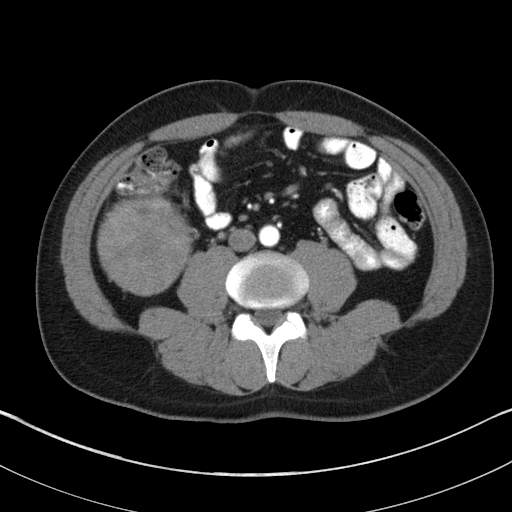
Picture 1: Contrast-enhanced CT (arterial phase), axial slice, soft-tissue window (W 400, L 50).
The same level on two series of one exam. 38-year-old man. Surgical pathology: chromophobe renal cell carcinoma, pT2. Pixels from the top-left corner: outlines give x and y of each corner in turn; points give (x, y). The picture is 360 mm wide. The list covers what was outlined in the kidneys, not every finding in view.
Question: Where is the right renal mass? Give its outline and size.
Answer: <outline>160 196 178 208 191 228 191 251 185 267 169 286 156 293 136 294 123 290 103 270 97 249 98 232 104 216 115 204 122 200</outline>, 7.2 × 6.7 cm, mean 55 HU.
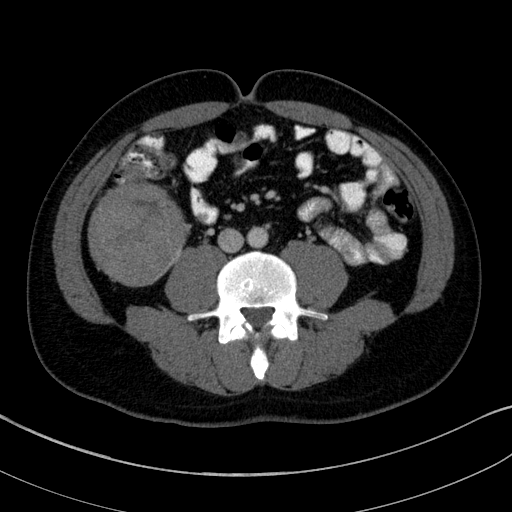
Picture 2: Venous-phase CT, axial slice, soft-tissue window (W 450, L 110), mean of 3 thin slices.
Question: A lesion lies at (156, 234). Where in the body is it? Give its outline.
Answer: Right renal mass, 7.5 × 6.8 cm, mean 75 HU; <outline>147 182 156 184 170 195 181 211 188 234 175 261 154 283 128 286 112 281 97 269 88 246 87 229 98 199 107 190 126 184</outline>.
The right renal mass measures 55 HU on picture 1 (arterial phase) and 75 HU on picture 2 (venous phase).